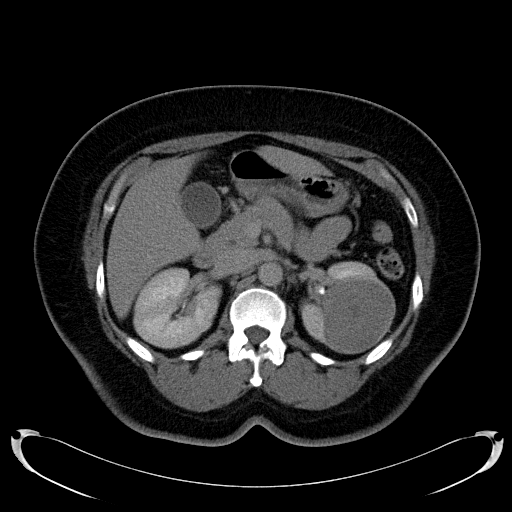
Picture 1: Axial slice of a contrast-enhanced CT, soft-tissue window (W 400, L 90).
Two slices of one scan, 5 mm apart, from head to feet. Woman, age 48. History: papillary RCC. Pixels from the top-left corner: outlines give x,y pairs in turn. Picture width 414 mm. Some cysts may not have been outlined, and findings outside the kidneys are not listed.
[{"finding": "right kidney", "details": "79 × 63 mm", "outline": "(171,267,185,268,191,276,204,274,221,286,222,292,211,326,198,339,182,347,166,349,148,343,137,335,133,323,135,302,151,276)"}, {"finding": "left kidney", "outline": "(333,263,364,263,383,283,361,275,348,275,333,282,327,288,321,302,326,345,313,339,302,323,301,300,307,295,308,287)"}, {"finding": "left renal mass", "details": "68 mm in long axis, averaging 50 HU", "outline": "(349,276,361,276,382,283,390,290,395,311,389,330,364,351,335,351,327,346,324,335,323,298,327,288,337,280)"}]
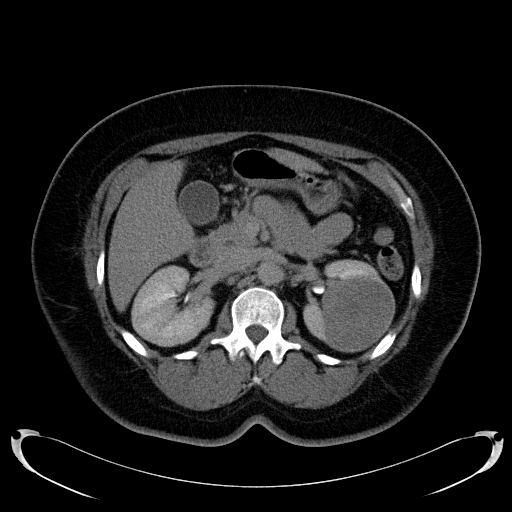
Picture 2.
[{"finding": "right kidney", "details": "71 × 63 mm", "outline": "(173,264,184,267,190,275,198,274,211,288,211,298,215,303,208,325,196,338,183,344,165,347,138,336,132,325,131,311,136,293,148,276,160,268)"}, {"finding": "left kidney", "details": "mean 115 HU", "outline": "(350,259,371,264,384,282,369,275,350,275,331,281,322,296,313,294,317,300,321,299,326,342,316,338,305,325,302,311,307,301,307,290,317,273,322,272,327,263)"}, {"finding": "left renal mass", "details": "68 × 60 mm, about 50 HU", "outline": "(358,275,369,276,385,283,390,289,395,307,390,326,374,344,359,351,340,351,328,346,321,302,327,285,334,280)"}]